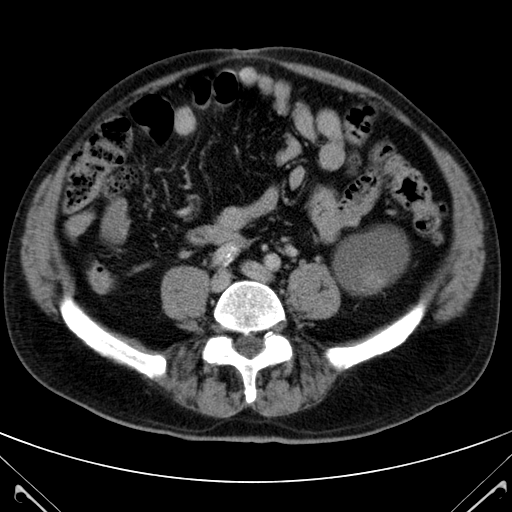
Picture 1: Axial slice of a venous-phase CT, soft-tissue window.
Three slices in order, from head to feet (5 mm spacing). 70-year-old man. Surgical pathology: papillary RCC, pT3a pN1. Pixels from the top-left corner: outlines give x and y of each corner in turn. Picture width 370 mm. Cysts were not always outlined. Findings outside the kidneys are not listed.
The picture shows a left renal mass, 60 mm in long axis; <outline>381 225 391 225 401 230 409 253 405 268 399 277 376 293 365 295 351 294 340 285 332 265 340 241</outline>.
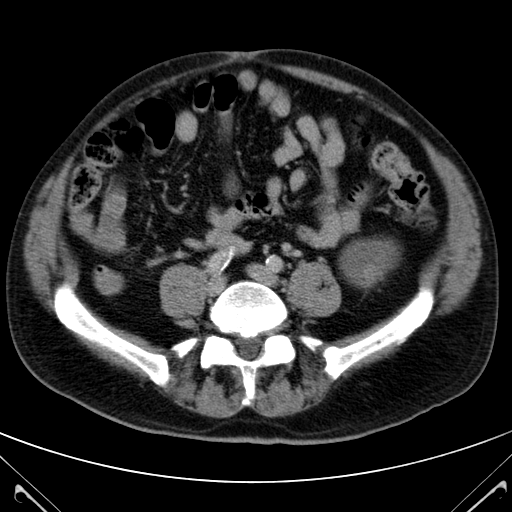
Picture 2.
The outer part of the left renal mass is seen (47 × 36 mm); <outline>359 239 391 239 400 247 398 265 366 290 347 281 338 262 341 251 346 245</outline>.
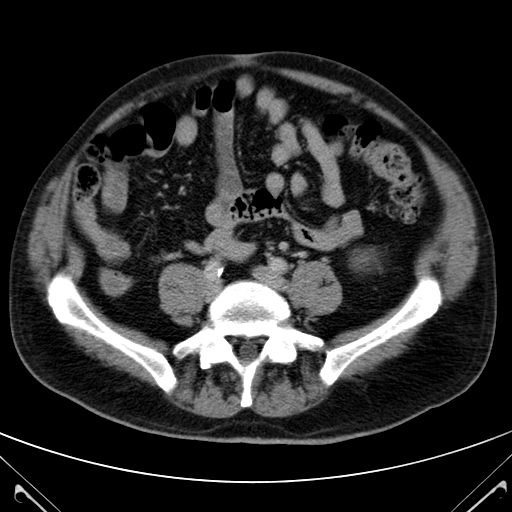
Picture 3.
The picture shows the outer part of the left renal mass, 25 × 20 mm; <outline>375 248 378 253 381 270 374 268 368 271 355 271 349 265 351 252 355 249</outline>.